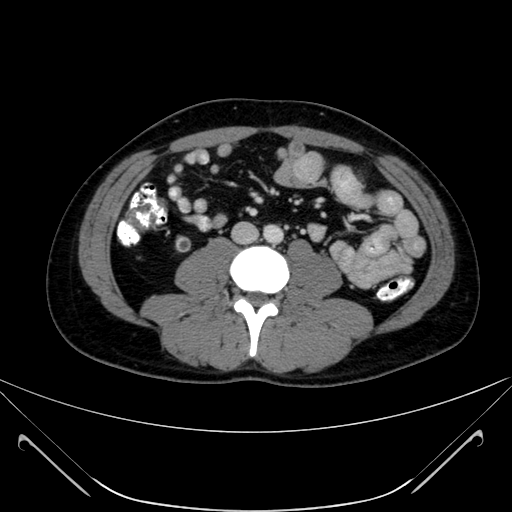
Axial slice of a venous-phase CT, soft-tissue window (W 360, L 60).
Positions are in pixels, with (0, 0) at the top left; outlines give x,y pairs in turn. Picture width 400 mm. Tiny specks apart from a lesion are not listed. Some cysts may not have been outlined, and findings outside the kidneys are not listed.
Right kidney: outline (179,236,186,237,189,240,183,238,179,242,178,247,181,251,178,251,176,247,176,241).